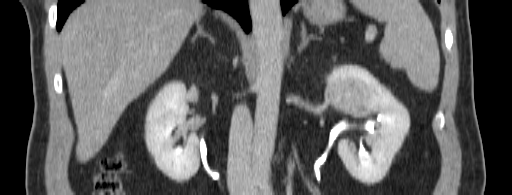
Coronal reformat of a contrast-enhanced CT, soft-tissue window (W 400, L 40).
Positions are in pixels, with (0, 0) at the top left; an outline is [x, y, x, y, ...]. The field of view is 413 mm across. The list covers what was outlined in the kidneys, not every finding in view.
[{"finding": "right kidney", "details": "8.3 × 4.5 cm", "outline": "[172, 80, 182, 81, 187, 89, 193, 84, 197, 91, 196, 101, 190, 102, 189, 106, 193, 109, 196, 132, 201, 139, 200, 163, 194, 175, 182, 182, 168, 178, 156, 167, 144, 137, 148, 106, 161, 87]"}, {"finding": "tumor in the left kidney", "details": "3.9 cm in long axis, about 100 HU", "outline": "[339, 77, 358, 77, 370, 87, 370, 104, 366, 110, 357, 114, 340, 113, 325, 103, 325, 87]"}, {"finding": "left kidney", "outline": "[336, 65, 359, 65, 388, 87, 408, 111, 409, 129, 386, 175, 371, 185, 353, 178, 344, 166, 337, 146, 338, 140, 346, 136, 358, 147, 360, 130, 341, 132, 340, 122, 345, 118, 352, 124, 363, 122, 364, 117, 351, 115, 366, 110, 372, 101, 372, 90, 358, 76, 339, 76, 325, 85, 326, 75]"}]
Pathology of the tumor in the left kidney: clear cell renal cell carcinoma.